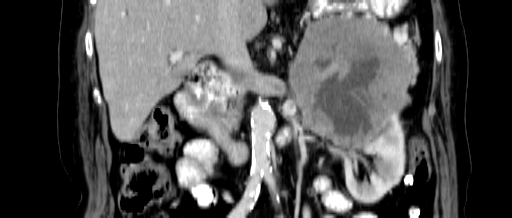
Coronal reformat of a contrast-enhanced CT, soft-tissue window.
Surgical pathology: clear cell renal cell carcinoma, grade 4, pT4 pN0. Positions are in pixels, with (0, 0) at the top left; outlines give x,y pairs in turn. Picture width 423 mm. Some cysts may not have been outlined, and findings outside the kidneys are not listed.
The picture shows the region outlined for the tumor in the left kidney, outline (331,15,369,15,383,22,388,28,389,41,380,51,382,86,392,94,404,94,409,98,409,102,376,141,366,147,356,147,339,153,329,143,301,123,301,109,289,81,289,70,304,31,310,22). The picture shows the left kidney, outline (398,118,405,132,404,172,398,184,377,202,368,205,358,202,345,184,341,152,366,147,376,141).